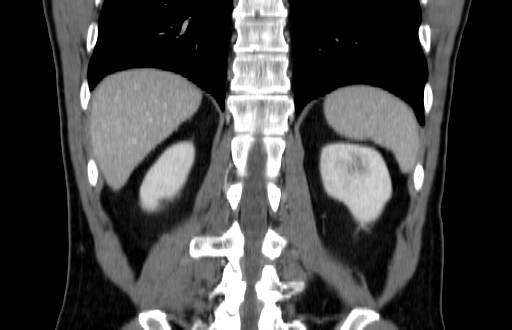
TECHNIQUE: Contrast-enhanced CT, coronal reformat, soft-tissue window (W 400, L 90).
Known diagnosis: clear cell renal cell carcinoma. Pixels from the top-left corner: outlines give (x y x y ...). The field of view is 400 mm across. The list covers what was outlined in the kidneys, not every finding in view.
FINDINGS:
1. The picture shows the right kidney, 66 mm in long axis, about 190 HU; outline (179 141 192 141 195 147 194 162 179 194 172 200 164 202 160 210 143 210 139 204 139 190 146 171 165 148).
2. The picture shows the left kidney, 73 mm in long axis, averaging 185 HU; outline (333 141 348 141 372 147 378 151 387 167 392 194 370 226 358 226 348 208 326 194 320 175 320 155 322 147).